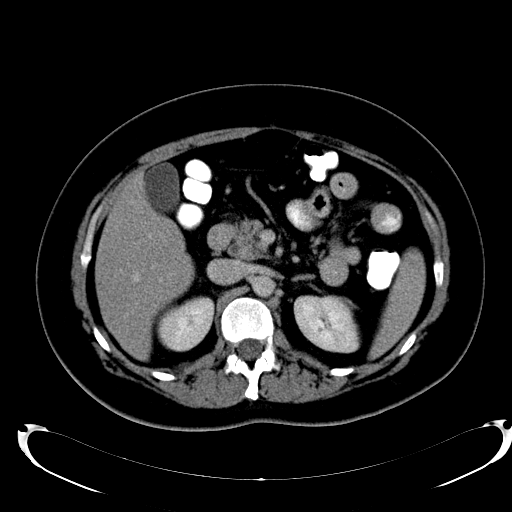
Picture 1: Axial slice of a contrast-enhanced CT, soft-tissue window (W 300, L 70).
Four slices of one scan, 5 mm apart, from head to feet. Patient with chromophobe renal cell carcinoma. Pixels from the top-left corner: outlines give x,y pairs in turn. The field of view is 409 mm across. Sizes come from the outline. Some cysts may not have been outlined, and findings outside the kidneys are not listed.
Right kidney: 5.4 cm in long axis, about 125 HU; outline (195,297,206,297,212,300,214,306,212,322,199,344,183,351,162,345,158,337,157,326,164,311). Left kidney: 6.4 × 4.4 cm, about 130 HU; outline (307,295,335,296,347,300,359,333,360,341,357,349,350,352,334,352,312,343,301,332,296,322,293,308,294,301).
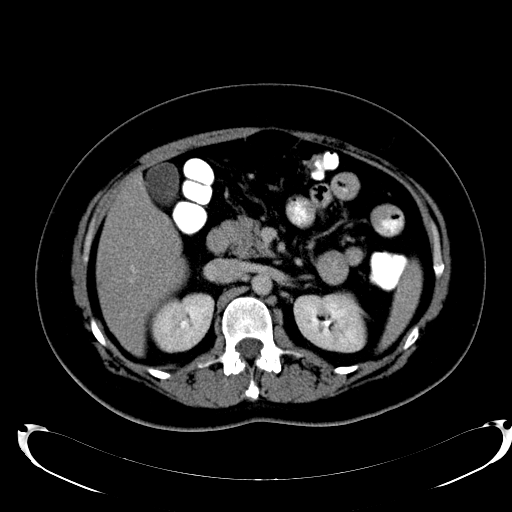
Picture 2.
Right kidney: 5.9 × 4.2 cm, mean 130 HU; outline (193,293,211,296,214,302,211,320,204,337,196,345,175,352,164,351,156,345,151,336,150,322,162,304). The left kidney is seen (6.6 × 5.0 cm, mean 130 HU); outline (335,292,352,294,363,312,366,330,364,345,356,351,342,352,314,345,301,334,293,311,295,300,305,295,322,297).
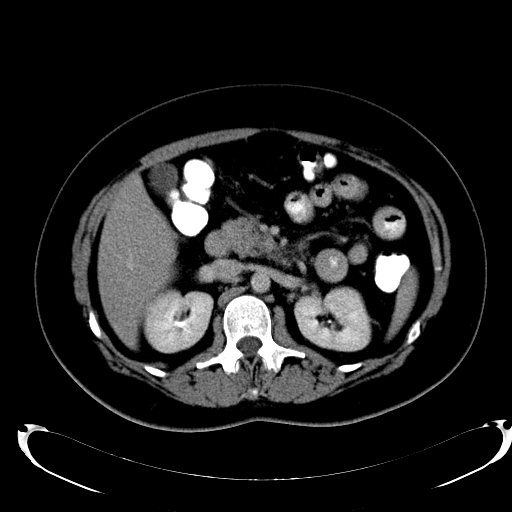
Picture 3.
Right kidney: 6.2 cm in long axis, about 130 HU; outline (169,289,176,289,182,296,192,291,208,293,213,305,207,329,197,342,176,352,166,353,147,341,144,331,146,309,156,296). Left kidney: 6.7 cm in long axis; outline (337,287,357,290,370,319,368,343,353,351,315,345,299,329,294,313,297,300,308,295,323,298).
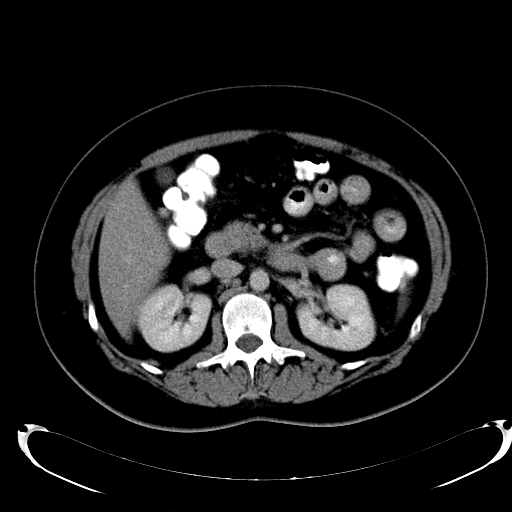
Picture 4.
The right kidney is seen (6.4 cm in long axis, mean 120 HU); outline (172,284,185,291,207,295,211,307,205,329,192,345,162,352,146,343,136,326,140,304,150,292,161,285). The picture shows the left kidney, 6.6 × 5.3 cm; outline (332,285,354,285,360,288,366,297,375,322,375,335,369,345,355,350,317,344,300,330,296,312,298,306,310,299,324,297).